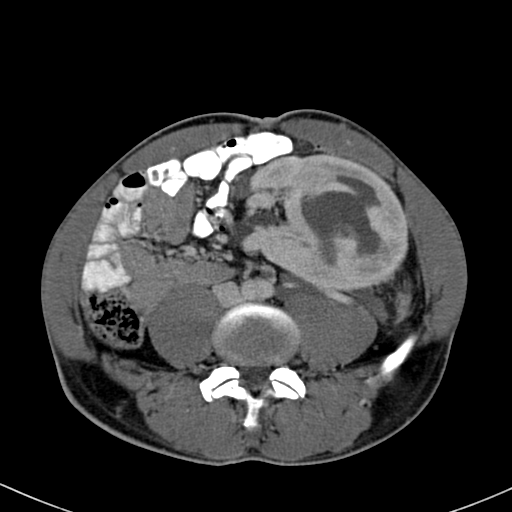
Picture 1: Axial slice of a contrast-enhanced CT, soft-tissue window (W 450, L 110).
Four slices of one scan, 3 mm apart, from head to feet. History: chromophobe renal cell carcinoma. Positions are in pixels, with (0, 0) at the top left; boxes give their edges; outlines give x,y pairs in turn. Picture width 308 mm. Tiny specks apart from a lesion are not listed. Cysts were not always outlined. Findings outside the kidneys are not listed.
The picture shows the left kidney, 105 × 78 mm; outline (313,154,327,154,348,159,369,169,388,183,403,208,408,229,408,248,402,264,387,281,347,291,314,286,269,261,260,249,257,229,260,224,271,220,274,209,268,212,259,210,254,212,249,210,249,198,252,194,250,182,255,172,275,159,290,156,306,157). Outer part of the region outlined for the mass in the left kidney: outline (326,192,348,194,360,201,363,211,359,211,357,204,351,204,348,220,331,241,323,242,314,235,300,213,300,201,308,194,313,196).
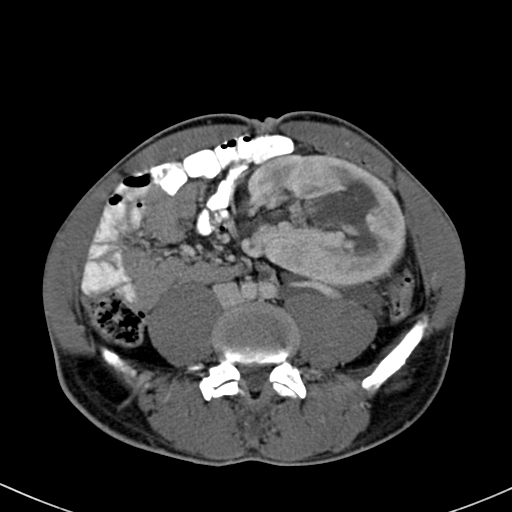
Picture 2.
The left kidney is seen (104 mm in long axis); outline (294,154,301,156,323,154,344,159,363,168,383,181,397,199,403,213,405,243,402,256,385,276,348,286,317,283,272,263,264,254,258,230,263,222,273,221,270,215,272,211,262,206,254,215,249,216,245,213,243,207,248,198,248,181,255,169,274,159). Edge of the region outlined for the mass in the left kidney (part 1 of 2): outline (328,194,342,194,353,198,354,203,349,203,345,209,345,220,327,230,313,226,305,213,305,207,309,201). Edge of the region outlined for the mass in the left kidney (part 2 of 2): box (left=356, top=203, right=360, bottom=207).
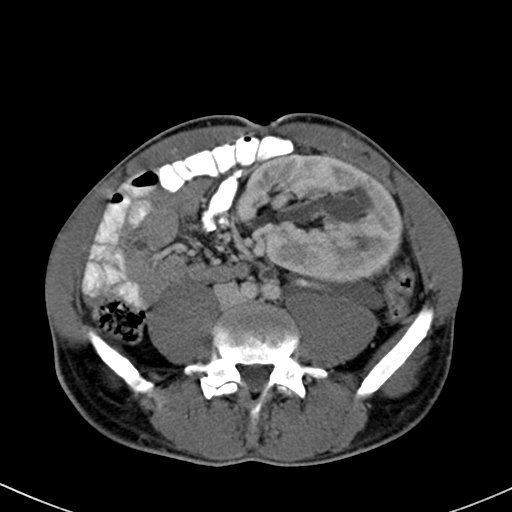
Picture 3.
The picture shows a cyst in the left kidney, 4 mm in long axis; box (left=263, top=172, right=267, bottom=177). Left kidney: 102 × 74 mm; outline (293,154,324,154,352,164,382,184,397,204,403,227,399,251,380,273,355,281,339,282,307,277,269,261,257,228,267,222,279,222,282,219,279,213,268,203,258,208,256,218,252,222,244,223,238,217,237,202,249,176,260,164). The edge of the region outlined for the mass in the left kidney is seen; outline (330,199,336,199,344,202,345,209,343,215,339,216,333,215,322,205,322,202).
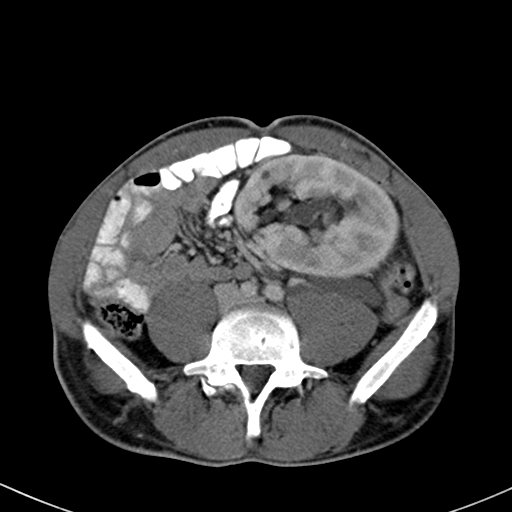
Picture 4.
A cyst in the left kidney is seen (6 × 5 mm); box (left=262, top=171, right=269, bottom=178). The left kidney is seen (101 mm in long axis); outline (290,154,322,154,347,164,377,183,392,199,399,218,397,242,379,267,360,276,315,276,280,267,268,258,260,244,258,233,242,230,234,215,234,203,250,174,260,164).